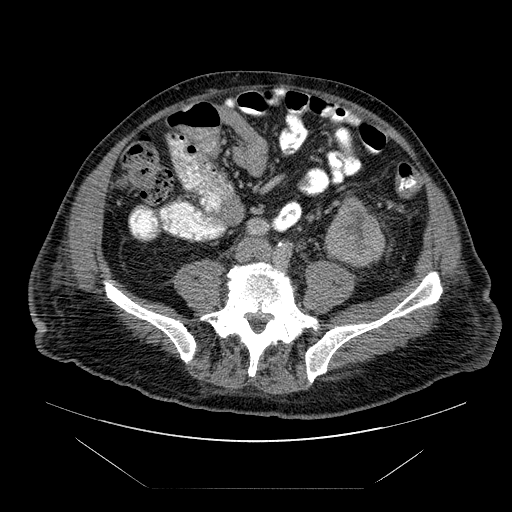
Picture 1: Contrast-enhanced CT, axial slice, soft-tissue window.
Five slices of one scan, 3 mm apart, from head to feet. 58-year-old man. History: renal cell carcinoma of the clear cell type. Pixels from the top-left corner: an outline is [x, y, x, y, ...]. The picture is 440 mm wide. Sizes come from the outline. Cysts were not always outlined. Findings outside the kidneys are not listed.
FINDINGS: A cyst in the left kidney is seen (64 × 51 mm); outline [347, 196, 356, 197, 376, 216, 385, 239, 385, 248, 380, 259, 369, 266, 359, 267, 340, 262, 329, 257, 326, 251, 327, 229, 342, 200].
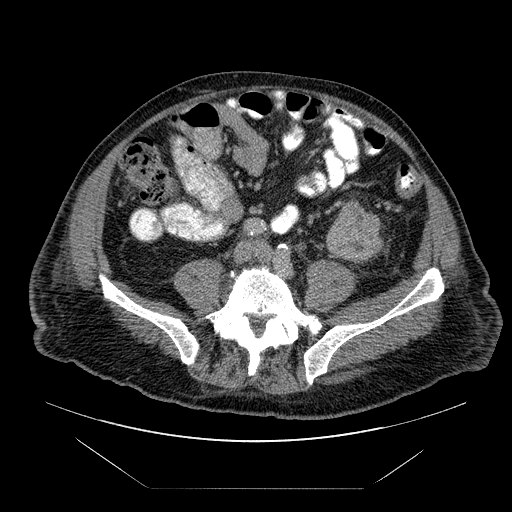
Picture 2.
FINDINGS: The picture shows a cyst in the left kidney, 56 mm in long axis; outline [351, 199, 377, 216, 380, 221, 379, 235, 383, 245, 376, 257, 362, 263, 334, 257, 326, 245, 328, 230, 342, 206].
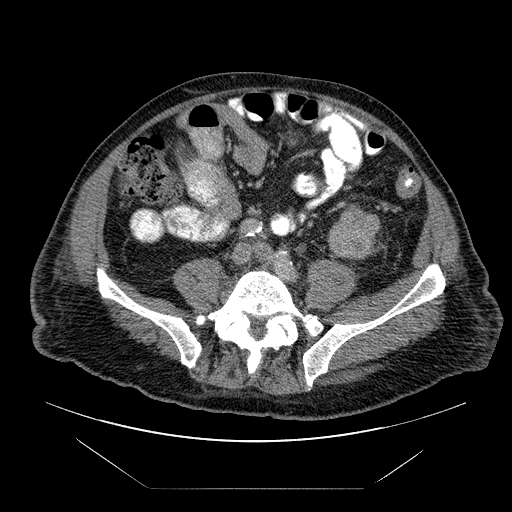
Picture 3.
FINDINGS: The outer part of the cyst in the left kidney is seen (50 mm in long axis); outline [351, 203, 358, 204, 361, 210, 378, 216, 380, 224, 380, 228, 374, 235, 373, 253, 360, 259, 336, 256, 330, 249, 327, 240, 329, 231, 333, 223, 338, 220, 341, 212].
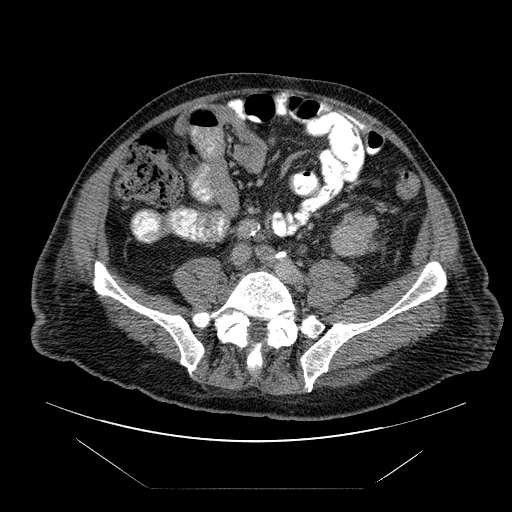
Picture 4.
FINDINGS: Outer part of the cyst in the left kidney: 46 × 38 mm; outline [358, 210, 362, 214, 373, 215, 378, 225, 373, 232, 373, 242, 371, 245, 370, 250, 355, 257, 341, 256, 333, 251, 330, 236, 333, 227, 339, 223, 345, 213].
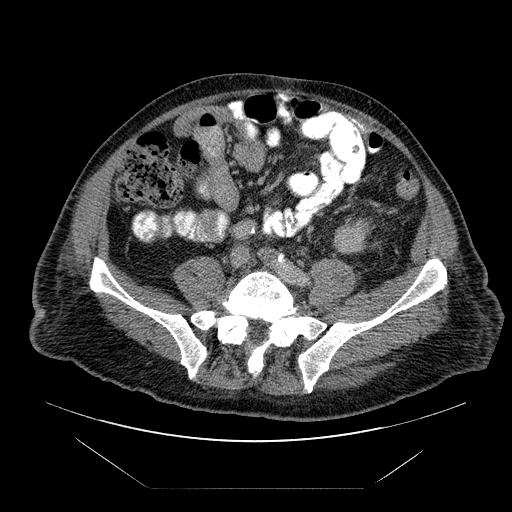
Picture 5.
FINDINGS: The edge of the cyst in the left kidney is seen (41 mm in long axis); outline [347, 216, 353, 216, 355, 218, 360, 217, 370, 218, 371, 219, 371, 224, 373, 226, 370, 234, 365, 238, 366, 241, 366, 248, 357, 253, 344, 254, 335, 250, 333, 246, 333, 239, 335, 230, 344, 223, 345, 219].